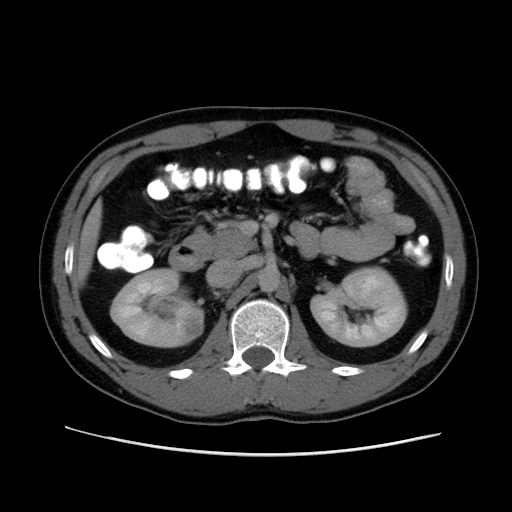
Picture 1: Contrast-enhanced CT, axial slice, soft-tissue window (W 450, L 110).
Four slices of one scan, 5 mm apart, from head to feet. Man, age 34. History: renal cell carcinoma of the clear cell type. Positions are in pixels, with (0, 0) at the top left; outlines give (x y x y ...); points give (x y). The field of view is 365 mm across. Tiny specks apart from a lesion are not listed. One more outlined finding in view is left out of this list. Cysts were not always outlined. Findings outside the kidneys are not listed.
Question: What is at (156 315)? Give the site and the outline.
Answer: Right kidney, 68 mm in long axis; outline (163 267 179 272 189 297 203 310 192 305 181 305 173 313 180 336 186 342 191 341 177 347 157 347 139 343 123 335 110 318 109 308 118 290 131 278 150 269).
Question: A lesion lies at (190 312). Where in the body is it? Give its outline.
Answer: Edge of the mass in the upper pole of the right kidney, 27 × 21 mm; outline (181 306 193 306 202 310 203 313 203 328 201 334 195 339 188 342 183 341 180 336 174 317 174 313).
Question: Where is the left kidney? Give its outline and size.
Answer: Outline (365 266 382 267 395 279 403 293 407 311 402 326 396 334 371 346 353 347 331 339 311 315 310 299 340 282 352 270), 71 mm in long axis.
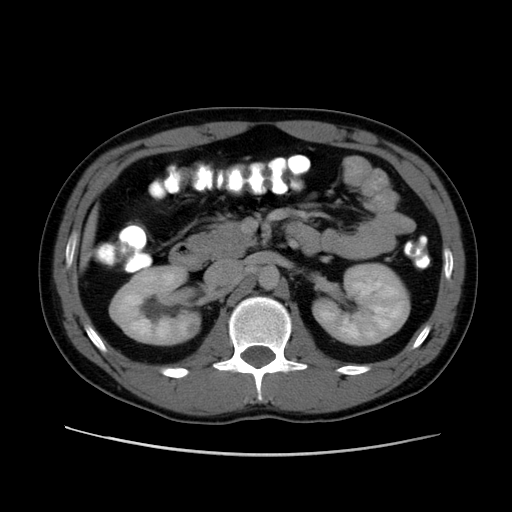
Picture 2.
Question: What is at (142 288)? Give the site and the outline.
Answer: Right kidney, 68 × 59 mm; outline (175 265 187 271 183 287 190 306 199 313 200 326 198 315 188 317 184 320 186 330 189 335 196 334 184 342 173 345 138 342 124 334 109 317 108 306 117 289 130 277 153 266).
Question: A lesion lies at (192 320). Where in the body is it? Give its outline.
Answer: Edge of the mass in the upper pole of the right kidney, 15 × 11 mm; outline (197 315 199 329 195 334 189 334 186 330 185 320 188 317).
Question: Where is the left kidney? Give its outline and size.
Answer: Outline (371 262 384 264 395 272 409 293 410 307 405 323 392 335 369 345 350 345 330 337 313 317 313 301 325 295 332 286 341 283 348 267), 71 mm in long axis.
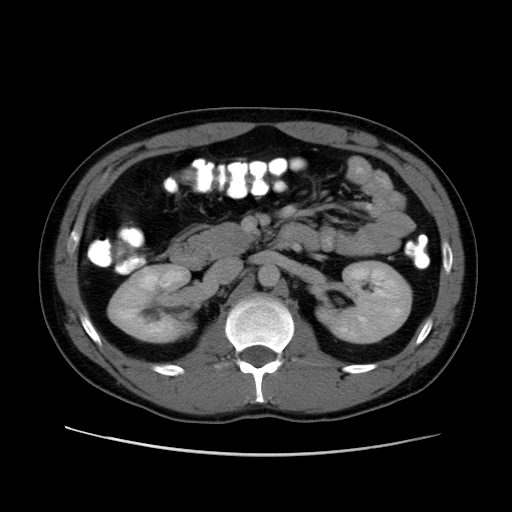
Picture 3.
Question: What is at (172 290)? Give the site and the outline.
Answer: Right kidney, 67 mm in long axis; outline (165 263 186 267 190 276 185 286 187 305 195 324 192 322 190 326 196 326 188 336 169 343 144 342 131 337 110 322 106 310 110 298 136 271 148 265).
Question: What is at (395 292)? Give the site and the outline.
Answer: Left kidney, 71 × 59 mm, about 150 HU; outline (359 261 380 261 396 269 411 289 411 305 406 321 390 335 373 343 350 343 333 336 318 320 315 314 316 306 326 298 332 300 336 297 343 299 343 307 352 304 350 299 335 289 337 283 341 281 343 268).
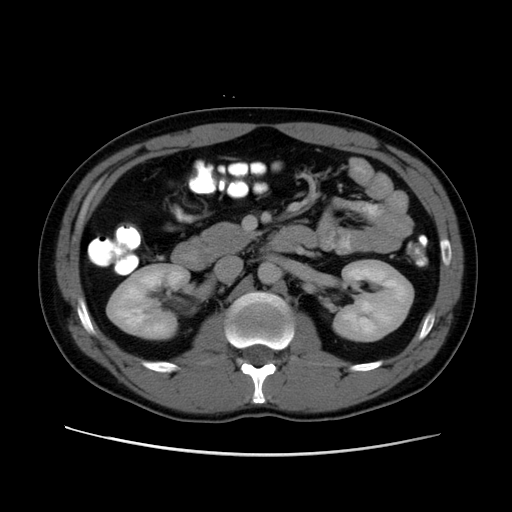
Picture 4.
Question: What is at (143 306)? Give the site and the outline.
Answer: Right kidney, 67 mm in long axis; outline (155 263 180 265 189 273 186 295 179 295 185 301 178 316 176 335 166 340 147 340 130 335 109 321 105 309 111 293 119 283 138 269).
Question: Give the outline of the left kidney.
Answer: Outline (362 259 375 259 387 263 399 270 413 289 412 303 403 323 382 339 370 342 357 342 345 339 338 336 331 325 334 315 330 310 332 296 340 294 337 286 341 278 341 270 348 263), 65 × 58 mm.